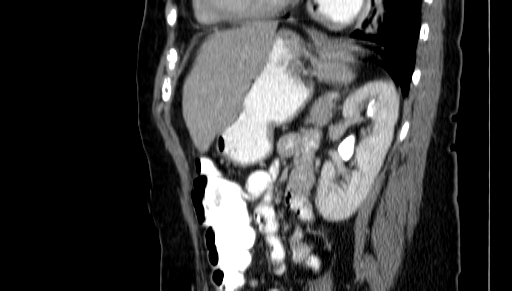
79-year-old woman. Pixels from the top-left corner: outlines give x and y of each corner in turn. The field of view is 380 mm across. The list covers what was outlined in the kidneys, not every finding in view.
Left kidney: <outline>388 79 394 85 399 103 391 142 382 165 356 212 347 219 328 221 319 213 315 202 322 166 326 160 339 155 345 137 353 133 358 140 360 129 370 122 364 120 346 126 342 107 347 97 369 81</outline>.
Contrast-enhanced CT (delayed phase), sagittal reformat, soft-tissue window (W 400, L 90).